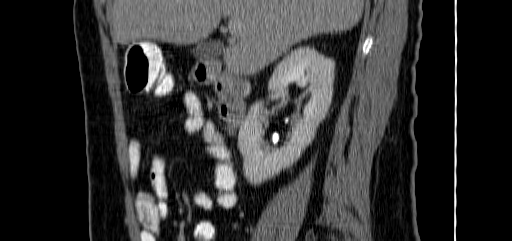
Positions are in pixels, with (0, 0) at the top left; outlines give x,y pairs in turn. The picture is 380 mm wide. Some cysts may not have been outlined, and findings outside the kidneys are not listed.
FINDINGS: Right kidney: outline (298,47,312,47,332,59,334,63,332,95,327,112,311,142,289,167,261,183,251,183,244,173,244,158,238,146,240,126,249,108,258,101,265,100,268,83,276,64).
Sagittal reformat of a contrast-enhanced CT (delayed phase), soft-tissue window.